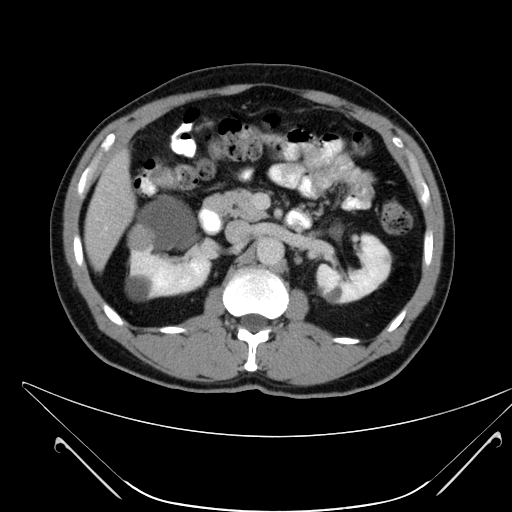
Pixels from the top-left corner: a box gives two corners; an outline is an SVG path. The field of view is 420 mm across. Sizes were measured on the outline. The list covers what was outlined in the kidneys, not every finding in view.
- Right renal cyst: 2.5 cm in long axis; outline M142 274L150 278L152 285L148 299L138 301L129 297L125 288L127 276Z
- Edge of the mass in the middle part of the right kidney: 2.5 × 2.3 cm; outline M134 225L140 227L142 234L153 236L147 245L146 252L130 250L127 245L128 231Z
- Right kidney: outline M197 234L204 241L211 262L206 282L187 293L148 299L152 282L143 273L129 275L130 251H165L169 256H181Z
- Left renal cyst (no. 1): 1.7 cm in long axis; outline M336 285H338L340 286L342 291L339 300L336 303L328 302L326 300L325 294Z
- Left kidney: outline M365 232L378 237L390 254L384 258L385 261L391 262L387 279L378 288L355 301L337 303L343 292L338 284L323 297L317 287L315 273L318 264L324 261L321 258L323 252L332 247L343 270L349 267L357 269L360 264L353 246V236Z
- Edge of the left renal cyst (no. 2): 0.7 cm in long axis; box x1=385 y1=256 x2=391 y2=261
Contrast-enhanced CT (venous phase), axial slice, soft-tissue window.